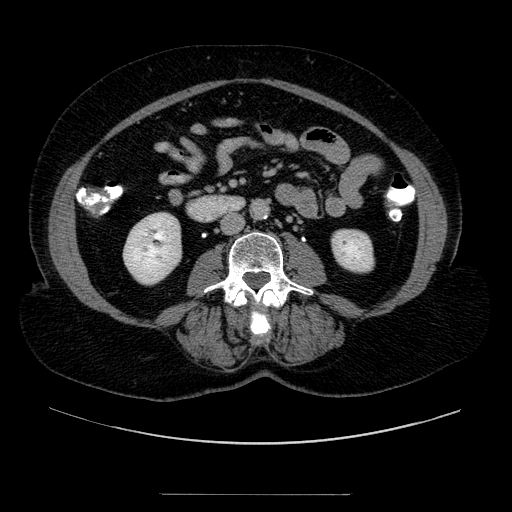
TECHNIQUE: Contrast-enhanced CT (delayed phase), axial slice, soft-tissue window.
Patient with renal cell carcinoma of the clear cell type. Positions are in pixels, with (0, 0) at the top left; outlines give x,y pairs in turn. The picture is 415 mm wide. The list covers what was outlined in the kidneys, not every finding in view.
FINDINGS:
1. Right kidney: 6.3 × 4.7 cm; outline (157,212,167,212,179,221,181,257,178,266,166,278,154,285,143,285,131,277,122,257,123,247,132,227,143,217).
2. The picture shows the left kidney, 4.4 × 3.4 cm; outline (352,229,365,232,372,243,375,261,371,271,356,273,338,265,330,243,333,231).